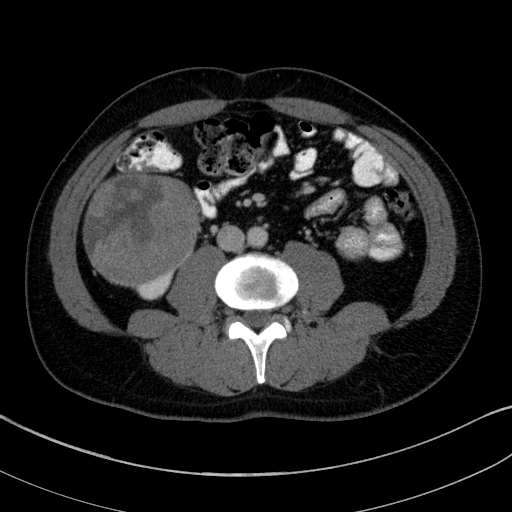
TECHNIQUE: Contrast-enhanced CT (venous phase), axial slice, soft-tissue window, mean of 3 thin slices.
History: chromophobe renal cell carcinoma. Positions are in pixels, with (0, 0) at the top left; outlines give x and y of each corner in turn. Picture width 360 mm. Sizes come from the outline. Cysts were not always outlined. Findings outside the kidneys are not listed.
FINDINGS:
1. A tumor in the right kidney is seen (88 × 81 mm); <outline>123 174 157 175 177 179 190 189 198 210 199 229 192 253 175 269 153 281 132 288 111 283 92 265 83 240 85 214 95 190 102 181</outline>.
2. The right kidney is seen; <outline>175 270 169 287 161 297 157 299 145 300 140 298 138 293 133 289 141 285 153 282 166 273</outline>.